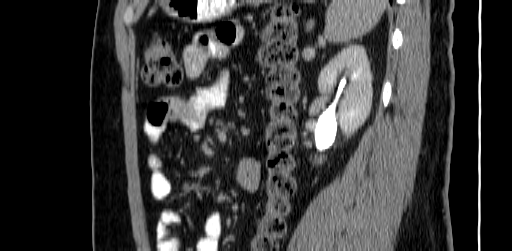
Contrast-enhanced CT (delayed phase), sagittal reformat, soft-tissue window (W 360, L 60).
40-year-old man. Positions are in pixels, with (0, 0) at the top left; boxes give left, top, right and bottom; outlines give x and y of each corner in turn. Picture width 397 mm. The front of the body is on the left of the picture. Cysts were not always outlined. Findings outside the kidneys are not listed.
[{"finding": "left kidney (part 1 of 2)", "details": "1.1 cm in long axis", "box": "<box>312 154 324 163</box>"}, {"finding": "left kidney (part 2 of 2)", "details": "7.3 × 4.4 cm", "outline": "<outline>346 45 362 45 372 74 371 105 363 124 350 137 344 137 339 129 322 118 317 108 317 81 322 68</outline>"}]